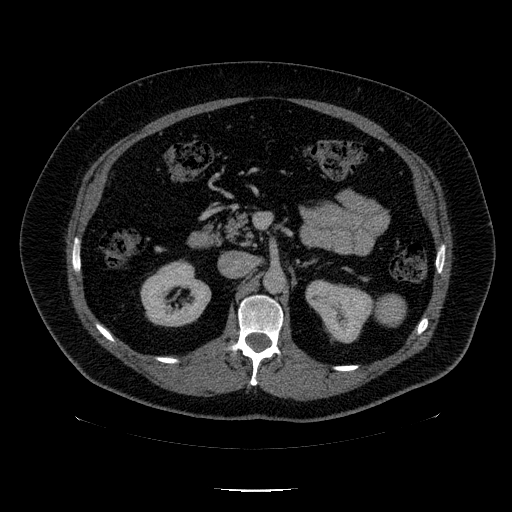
TECHNIQUE: Contrast-enhanced CT, axial slice, soft-tissue window.
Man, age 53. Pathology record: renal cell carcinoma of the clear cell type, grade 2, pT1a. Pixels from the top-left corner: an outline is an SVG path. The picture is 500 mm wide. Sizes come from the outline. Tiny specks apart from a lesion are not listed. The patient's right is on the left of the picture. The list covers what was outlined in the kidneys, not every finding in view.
FINDINGS:
1. The right kidney is seen (7.0 cm in long axis); outline M185 260L193 266L195 278L209 287L210 300L193 322L181 326L156 325L145 316L140 293L142 284L165 264Z.
2. A mass in the upper pole of the left kidney is seen (2.5 × 2.4 cm); outline M317 280L322 281L328 290L326 301L321 304H314L307 301L305 294L307 285Z.
3. The left kidney is seen; outline M320 280L357 287L372 297V312L359 337L354 341L341 342L330 336L319 315L307 302L320 305L326 302L329 290Z.